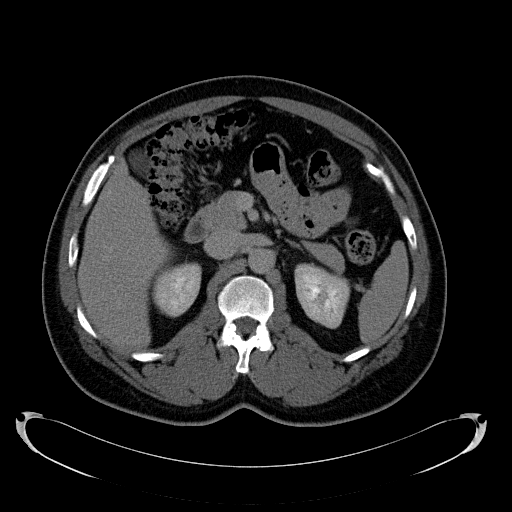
Picture 1: Axial slice of a contrast-enhanced CT, soft-tissue window (W 450, L 110).
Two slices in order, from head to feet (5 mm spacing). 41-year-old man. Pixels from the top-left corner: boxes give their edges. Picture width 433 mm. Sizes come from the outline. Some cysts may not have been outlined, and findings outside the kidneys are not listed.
FINDINGS:
1. The right kidney is seen (5.4 × 3.9 cm, about 140 HU); box (left=151, top=262, right=201, bottom=317).
2. The picture shows the left kidney, 6.4 × 4.6 cm, about 155 HU; box (left=294, top=263, right=349, bottom=328).
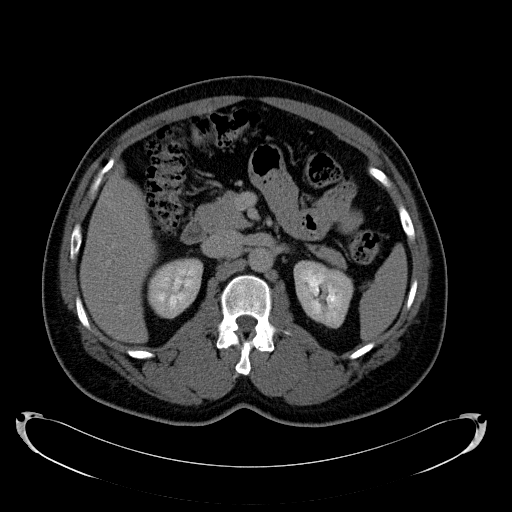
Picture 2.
FINDINGS:
1. Right kidney: 6.0 × 4.3 cm, averaging 150 HU; box (left=146, top=257, right=203, bottom=318).
2. Left kidney: 6.6 cm in long axis, mean 155 HU; box (left=293, top=260, right=354, bottom=328).